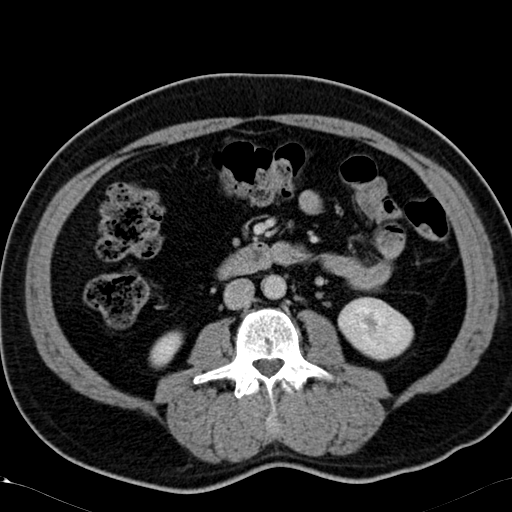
Picture 1: Axial slice of a contrast-enhanced CT, soft-tissue window (W 350, L 50).
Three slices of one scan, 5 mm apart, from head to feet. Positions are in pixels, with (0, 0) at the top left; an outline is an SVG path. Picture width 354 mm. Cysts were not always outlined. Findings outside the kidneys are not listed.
FINDINGS:
1. The right kidney is seen (31 × 17 mm, about 105 HU); outline M171 331H180L182 334V342L174 357L163 367L156 368L152 367L149 358L150 351L157 339Z.
2. The left kidney is seen (54 × 40 mm, averaging 125 HU); outline M359 297L381 299L410 321L413 331L411 342L401 354L380 360L364 355L339 330V312L351 300Z.
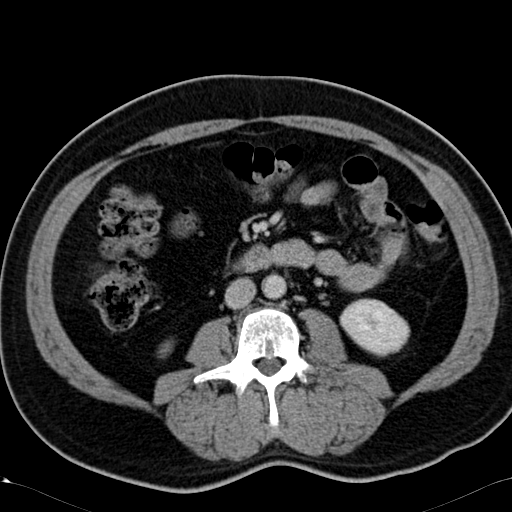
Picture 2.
FINDINGS:
1. Right kidney: 12 × 6 mm, averaging 15 HU; outline M166 342H170V350L164 356H160V347Z.
2. The picture shows the left kidney, 50 × 36 mm, mean 125 HU; outline M363 298L380 300L407 321L409 329L407 341L394 353L380 356L371 353L352 340L339 322L344 308Z.
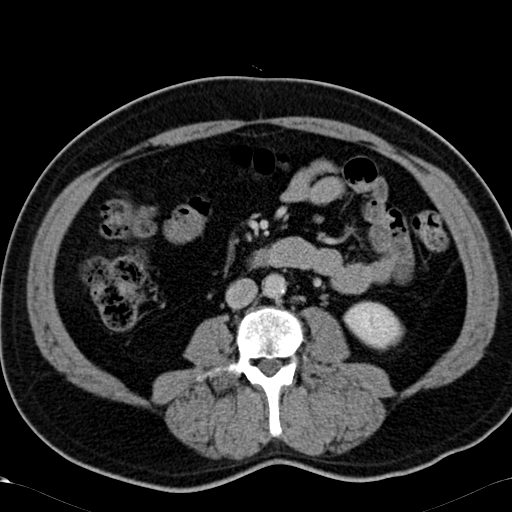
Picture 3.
FINDINGS: Left kidney: 44 × 31 mm, averaging 120 HU; outline M364 300L380 303L394 313L404 326V333L397 344L386 349L373 348L360 342L348 330L343 318L345 311Z.